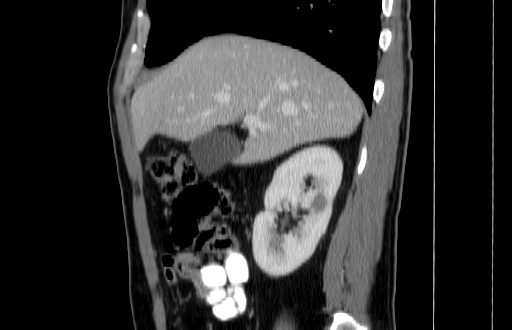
Sagittal reformat of a contrast-enhanced CT, soft-tissue window (W 400, L 90).
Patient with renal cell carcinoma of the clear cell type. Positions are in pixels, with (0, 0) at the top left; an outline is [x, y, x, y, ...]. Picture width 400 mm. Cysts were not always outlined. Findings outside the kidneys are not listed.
- Right kidney: 11.3 cm in long axis; outline [326, 144, 337, 151, 343, 164, 341, 182, 326, 229, 310, 258, 289, 274, 273, 278, 253, 259, 252, 225, 255, 215, 263, 210, 264, 193, 276, 167, 303, 147]